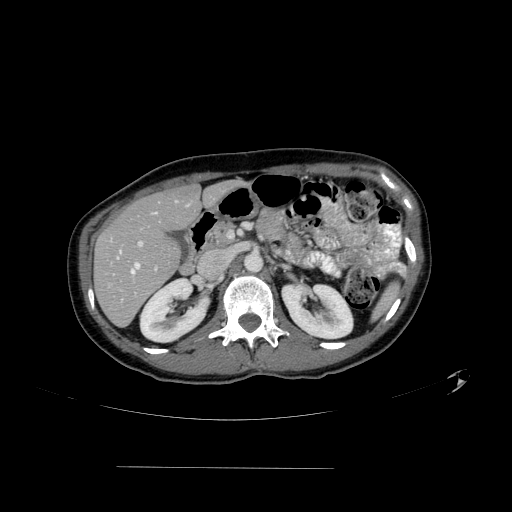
Picture 1: Contrast-enhanced CT (venous phase), axial slice, soft-tissue window.
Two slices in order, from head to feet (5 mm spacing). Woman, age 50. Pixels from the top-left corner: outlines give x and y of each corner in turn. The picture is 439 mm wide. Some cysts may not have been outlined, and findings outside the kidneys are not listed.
- Right kidney: 64 mm in long axis; <outline>186 278 193 287 192 296 199 294 208 301 205 317 201 323 171 342 152 341 144 338 140 330 139 316 144 305 158 290 175 279</outline>
- Left kidney: 71 mm in long axis; <outline>303 283 311 286 319 283 330 286 345 299 352 314 352 331 339 338 321 338 303 331 290 317 283 303 283 285</outline>
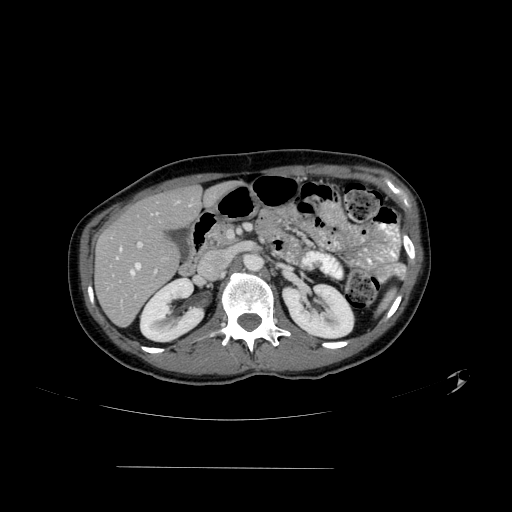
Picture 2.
- Right kidney: 63 × 45 mm; <outline>189 279 193 286 192 294 198 297 204 308 202 320 191 330 171 341 158 342 145 338 139 326 145 304 158 290 173 280</outline>
- Left kidney: 70 × 45 mm; <outline>320 283 331 285 345 297 352 311 352 330 338 338 323 338 305 331 290 317 283 300 283 288 288 286 311 288</outline>